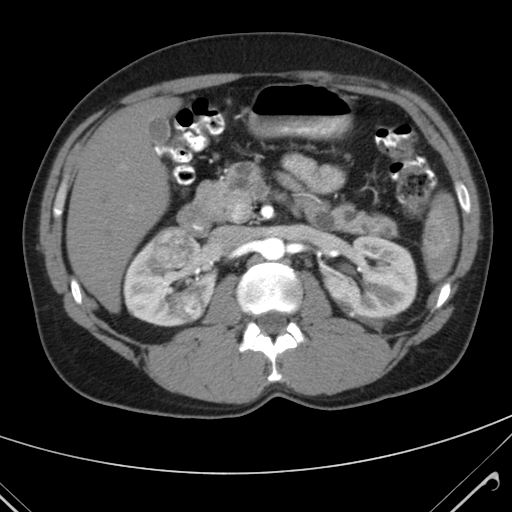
Picture 1: Contrast-enhanced CT (arterial phase), axial slice, soft-tissue window (W 400, L 40), mean of 3 thin slices.
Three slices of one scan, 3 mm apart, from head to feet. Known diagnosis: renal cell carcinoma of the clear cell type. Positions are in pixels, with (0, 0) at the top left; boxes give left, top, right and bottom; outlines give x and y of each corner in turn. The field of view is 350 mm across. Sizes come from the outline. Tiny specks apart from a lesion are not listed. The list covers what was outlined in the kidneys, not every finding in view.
FINDINGS:
1. The picture shows the right kidney, <outline>151 239 151 255 161 266 177 269 188 263 195 253 195 241 215 272 213 292 205 307 201 297 190 289 174 295 171 311 184 324 162 326 146 322 129 313 125 304 124 282 129 264</outline>.
2. A mass in the right kidney is seen (31 mm in long axis, about 90 HU); <outline>169 227 179 227 184 229 193 238 195 243 194 253 191 260 183 266 178 268 167 268 161 266 152 255 152 239 159 230</outline>.
3. The left kidney is seen (64 × 55 mm, mean 110 HU); <outline>365 236 381 238 393 242 409 253 414 264 416 290 413 301 403 311 387 317 363 316 355 314 349 307 331 296 324 280 324 274 330 269 348 275 362 290 362 274 356 263 351 257 355 239</outline>.
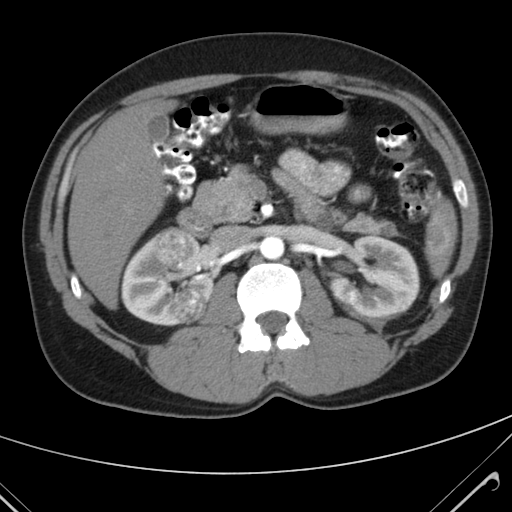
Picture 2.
FINDINGS:
1. Right kidney: <outline>156 235 155 256 170 268 179 266 192 256 193 238 198 242 213 279 212 292 206 303 200 292 191 286 183 287 172 296 170 312 181 324 160 325 147 322 128 312 122 300 123 277 129 260</outline>.
2. Mass in the right kidney: 29 × 27 mm, averaging 95 HU; <outline>170 227 176 227 191 236 194 249 188 260 175 267 169 267 161 263 156 259 154 252 156 236 160 231</outline>.
3. The picture shows the left kidney (part 1 of 2), 5 mm in long axis; <box>343 267 350 270</box>.
4. The picture shows the left kidney (part 2 of 2), 61 mm in long axis; <outline>372 236 390 240 406 248 413 258 418 274 418 290 414 301 405 311 384 317 366 316 355 312 333 295 330 282 334 274 345 276 360 290 365 286 374 286 365 280 362 269 373 266 374 259 358 259 353 256 354 242 359 238</outline>.
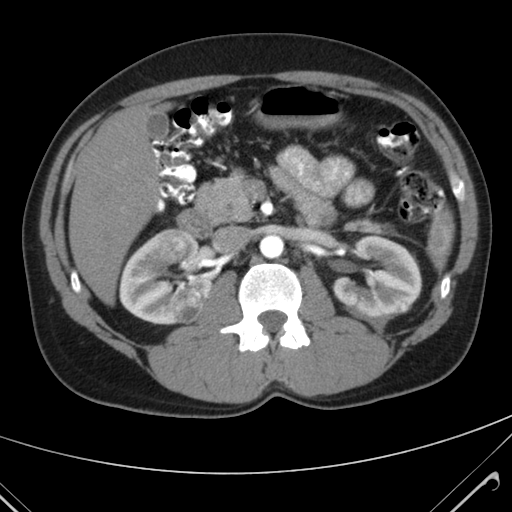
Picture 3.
FINDINGS:
1. The picture shows the right kidney, <outline>164 230 157 239 156 250 161 260 171 264 169 271 181 273 175 263 190 255 192 241 185 233 198 244 205 267 200 272 209 272 212 282 205 300 201 292 193 286 182 288 173 294 170 309 175 319 180 323 156 324 134 315 122 304 120 297 122 273 128 258 146 241</outline>.
2. A mass in the right kidney is seen (25 × 24 mm, averaging 90 HU); <outline>168 229 177 229 185 233 191 241 192 249 190 256 174 263 168 263 161 260 158 256 157 247 158 239 163 231</outline>.
3. The left kidney (part 1 of 2) is seen (5 mm in long axis); <box>343 267 350 270</box>.
4. Left kidney (part 2 of 2): 61 mm in long axis; <outline>374 236 393 241 404 247 416 261 420 275 420 289 406 312 367 316 340 302 333 291 333 283 342 276 347 276 358 286 368 287 367 273 382 268 375 260 361 258 354 252 355 242 361 238</outline>.